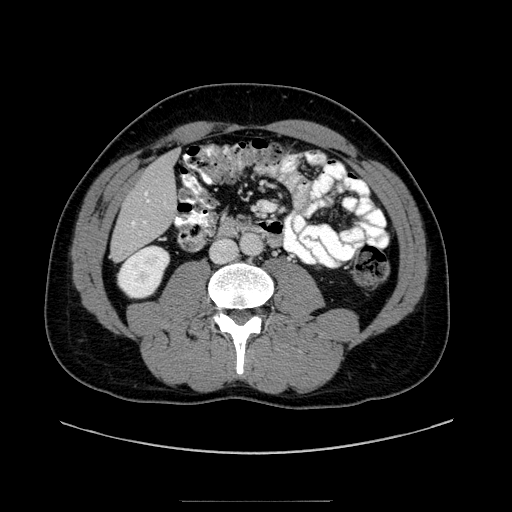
Picture 1: Axial slice of a contrast-enhanced CT, soft-tissue window.
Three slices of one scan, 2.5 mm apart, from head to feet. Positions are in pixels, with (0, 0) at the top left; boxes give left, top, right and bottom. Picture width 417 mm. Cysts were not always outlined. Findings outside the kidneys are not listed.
FINDINGS: The right kidney is seen (5.0 × 3.5 cm); <box>117 246 169 298</box>.
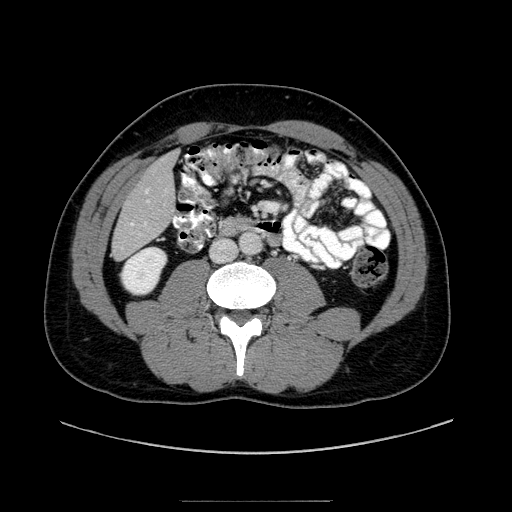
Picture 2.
FINDINGS: Right kidney: 4.5 cm in long axis; <box>119 247 167 296</box>.
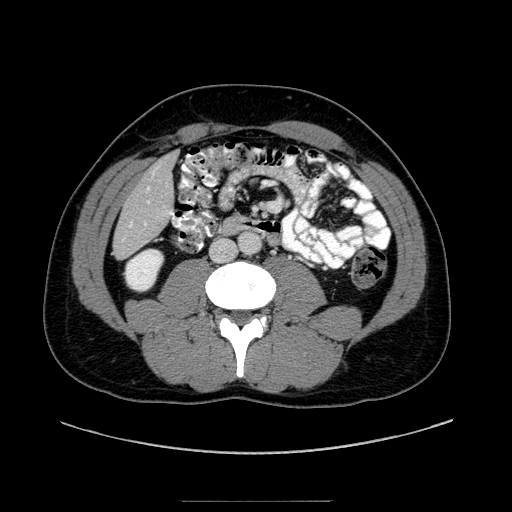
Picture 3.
FINDINGS: The right kidney is seen (4.0 × 2.9 cm); <box>123 249 164 292</box>.